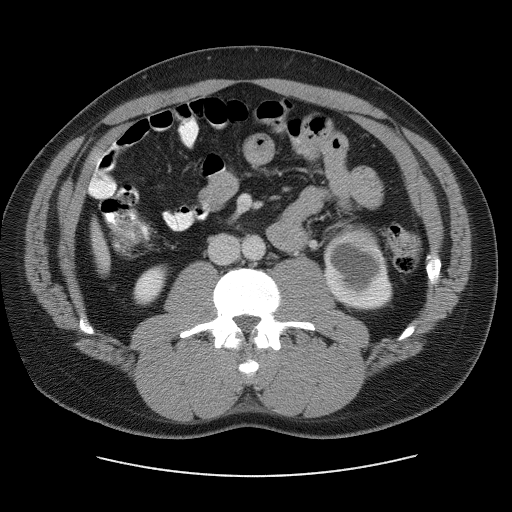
Picture 1: Contrast-enhanced CT, axial slice, soft-tissue window (W 400, L 40).
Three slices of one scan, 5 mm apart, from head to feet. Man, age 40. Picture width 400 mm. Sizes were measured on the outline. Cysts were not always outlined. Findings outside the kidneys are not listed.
FINDINGS:
1. The picture shows the right kidney, 3.4 cm in long axis.
2. Tumor in the left kidney: 4.5 × 4.4 cm.
3. Left kidney.
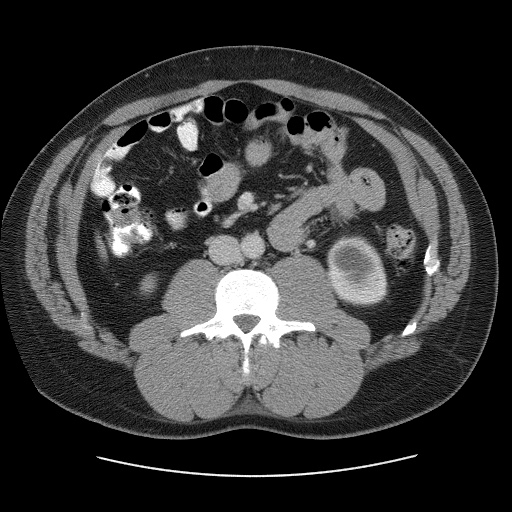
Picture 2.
FINDINGS:
1. Right kidney: 1.2 × 0.9 cm.
2. The picture shows the outer part of the tumor in the left kidney, 3.7 × 3.1 cm.
3. Left kidney.
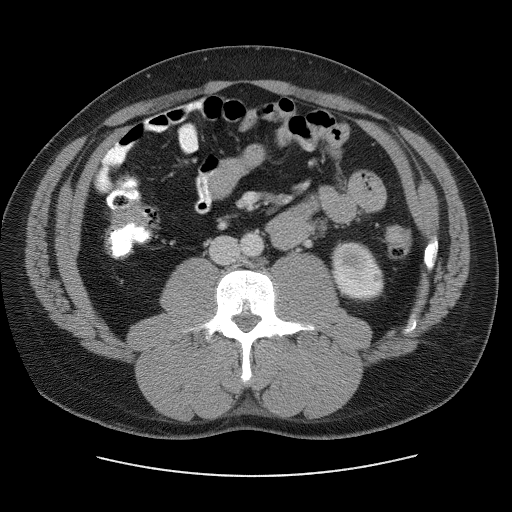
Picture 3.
FINDINGS:
1. The outer part of the tumor in the left kidney is seen (1.7 × 1.2 cm).
2. The picture shows the left kidney, 5.0 × 3.8 cm.
IMPRESSION: Tissue diagnosis of the tumor in the left kidney: papillary RCC.